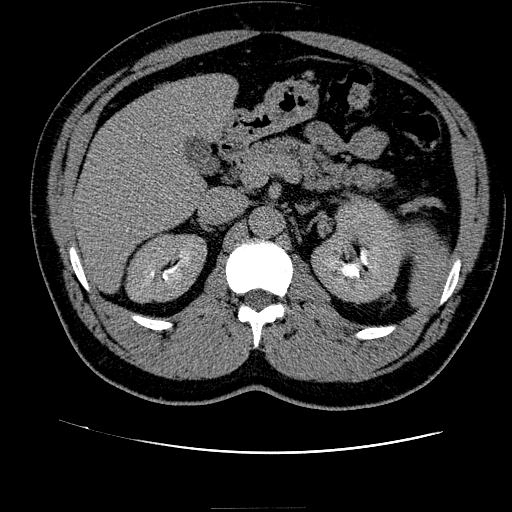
Delayed-phase CT, axial slice, soft-tissue window, mean of 5 thin slices.
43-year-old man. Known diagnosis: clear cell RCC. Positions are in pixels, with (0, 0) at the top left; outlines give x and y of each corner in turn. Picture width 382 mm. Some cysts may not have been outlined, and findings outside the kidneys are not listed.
| Finding | Details | Position |
|---|---|---|
| Right kidney | 7.1 cm in long axis | <outline>163 234 193 234 204 239 206 245 205 260 195 280 183 294 164 302 140 303 130 299 126 289 128 269 142 245</outline> |
| Left kidney | 8.0 × 6.7 cm | <outline>352 198 367 198 378 202 389 213 391 241 403 258 389 293 373 301 356 304 338 298 327 290 313 269 311 256 315 247 335 228 333 220 339 205</outline> |
| Outer part of the left renal mass | 3.9 cm in long axis | <outline>390 219 396 219 402 225 421 220 434 229 435 233 433 248 427 253 402 257 392 241</outline> |